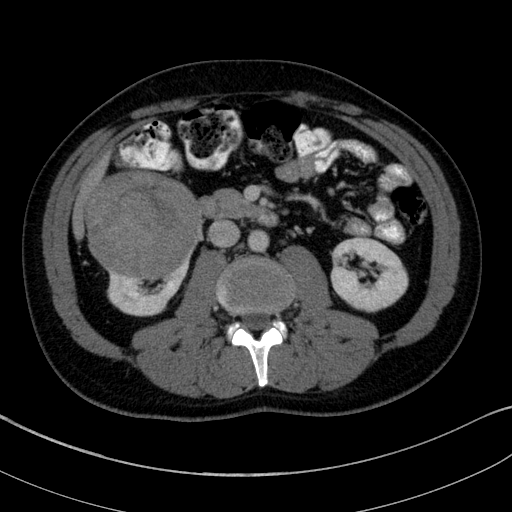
Picture 1: Contrast-enhanced CT (venous phase), axial slice, soft-tissue window, mean of 3 thin slices.
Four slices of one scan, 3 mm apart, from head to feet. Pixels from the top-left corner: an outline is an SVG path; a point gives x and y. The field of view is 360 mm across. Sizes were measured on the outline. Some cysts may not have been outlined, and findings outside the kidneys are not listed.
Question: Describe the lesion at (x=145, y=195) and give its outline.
Answer: Tumor in the right kidney, 8.7 cm in long axis; outline M124 172L154 173L179 181L193 195L201 215L202 237L169 275L155 279L126 277L107 271L88 247L84 206L88 195L102 179Z.
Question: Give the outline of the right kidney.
Answer: Outline M192 251L186 276L161 313L152 316L129 315L109 302L107 296L108 272L138 280H156L174 272Z.
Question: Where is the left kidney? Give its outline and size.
Answer: Outline M353 238H368L380 242L394 252L407 276V286L400 298L374 311L357 309L343 301L331 280L333 252L338 243Z, 5.8 × 4.9 cm.
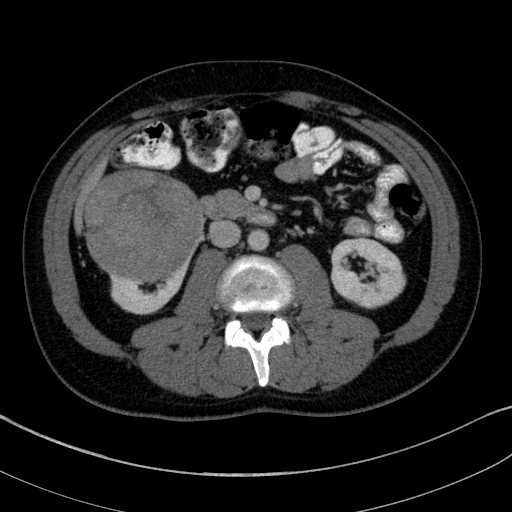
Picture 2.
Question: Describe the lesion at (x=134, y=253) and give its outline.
Answer: Tumor in the right kidney, 8.9 cm in long axis; outline M123 170L154 172L185 183L194 194L204 219L203 238L171 275L156 281H132L109 274L99 268L87 247L82 203L84 195L103 177Z.
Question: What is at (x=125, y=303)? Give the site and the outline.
Answer: Right kidney; outline M192 254L179 289L155 313H129L112 300L109 275L132 282H156L172 275Z.
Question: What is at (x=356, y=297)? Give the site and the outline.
Answer: Left kidney, 5.7 × 4.6 cm; outline M365 238L377 241L398 257L401 264L405 283L401 293L388 303L372 308L359 306L342 297L335 289L331 277L332 253L337 244L344 240Z.
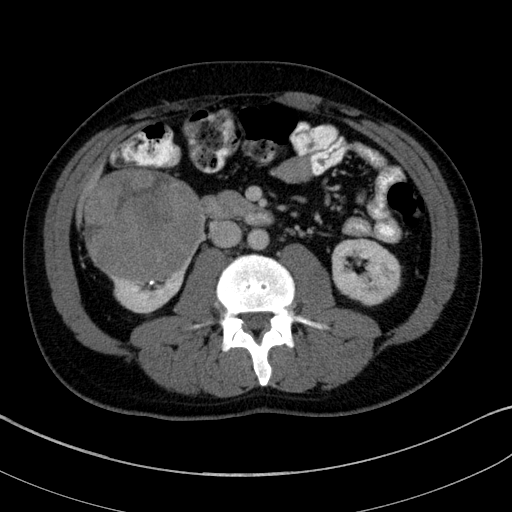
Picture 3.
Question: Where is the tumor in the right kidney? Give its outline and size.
Answer: Outline M125 168H142L166 173L185 182L196 194L205 218L204 238L192 256L170 277L160 281L150 279L142 283L110 277L96 267L88 255L83 236L84 215L80 199L84 191L95 186L103 176Z, 9.2 × 8.1 cm.
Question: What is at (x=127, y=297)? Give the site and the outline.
Answer: Right kidney; outline M191 257L178 292L151 313H134L115 299L110 278L135 284L150 280L161 282L178 271Z.
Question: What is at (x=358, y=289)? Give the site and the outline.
Answer: Left kidney, 5.4 cm in long axis; outline M366 239L385 248L399 263L400 284L398 290L387 299L372 305L363 304L342 293L335 285L332 272V254L339 242Z.
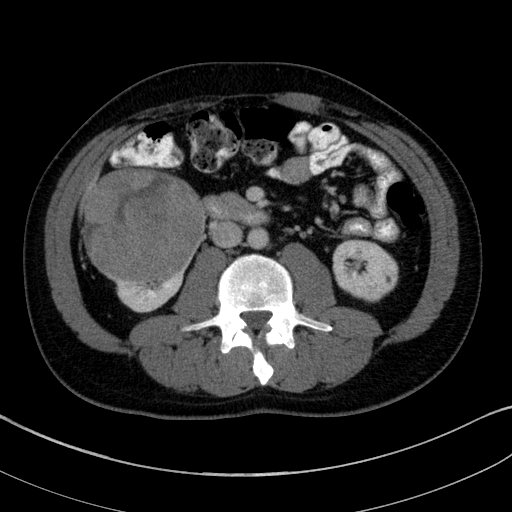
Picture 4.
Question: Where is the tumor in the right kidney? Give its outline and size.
Answer: Outline M123 168L159 171L185 181L198 195L205 215L204 238L185 265L163 281L141 284L112 279L98 271L87 256L81 234L84 215L80 206L85 190L104 175Z, 9.1 × 8.2 cm.
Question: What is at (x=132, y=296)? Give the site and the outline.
Answer: Right kidney; outline M191 258L179 289L160 307L148 313H139L118 299L113 280L135 285L163 282Z.
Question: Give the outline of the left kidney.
Answer: Outline M348 240H364L379 245L397 264L398 277L395 288L378 301L372 302L354 297L342 290L333 270V254L339 243Z, 5.0 cm in long axis.
The tumor in the right kidney proved to be chromophobe renal cell carcinoma.